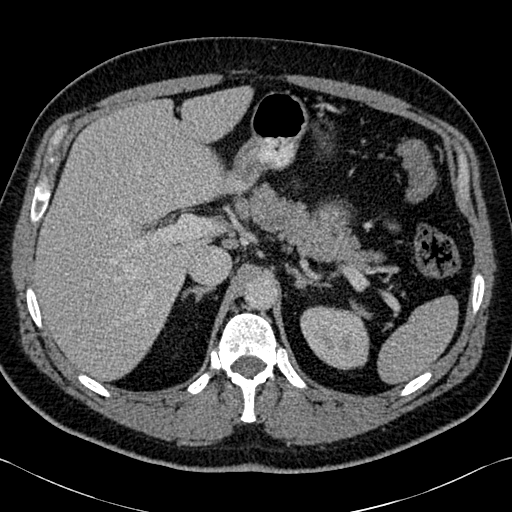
Picture 1: Axial slice of a contrast-enhanced CT, soft-tissue window (W 350, L 50).
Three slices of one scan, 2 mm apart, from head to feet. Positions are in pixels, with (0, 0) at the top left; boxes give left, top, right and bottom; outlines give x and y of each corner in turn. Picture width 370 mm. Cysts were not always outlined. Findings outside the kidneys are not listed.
The left kidney is seen (5.8 × 4.2 cm, averaging 90 HU); <outline>322 306 355 312 368 340 364 364 338 368 314 354 302 333 300 321 303 311</outline>.
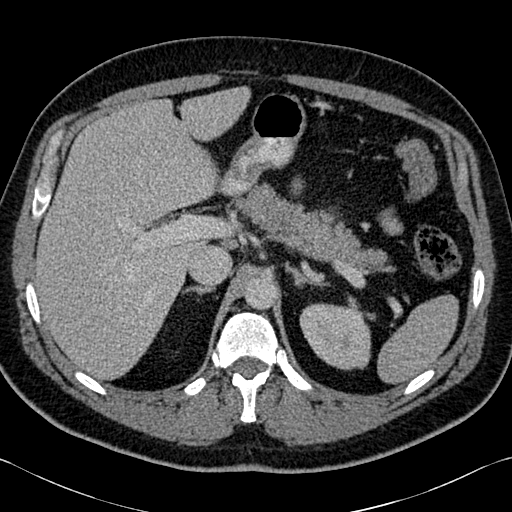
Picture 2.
The left kidney is seen (6.1 × 4.5 cm, averaging 90 HU); <outline>322 303 351 307 360 311 369 332 369 357 366 365 349 369 339 368 315 354 300 326 303 308</outline>.
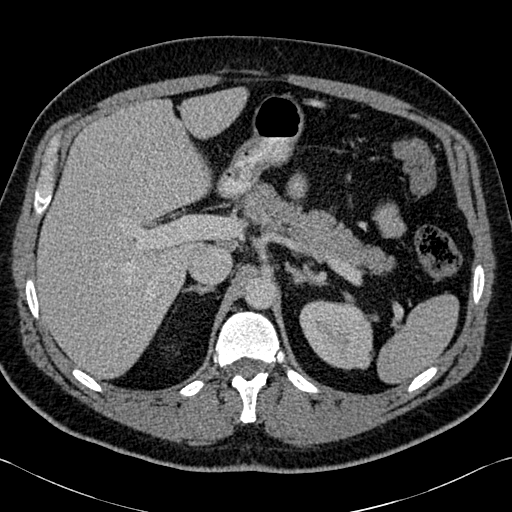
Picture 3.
The left kidney is seen (6.3 × 4.5 cm, about 90 HU); <outline>321 300 350 303 360 308 372 329 372 348 367 353 372 358 368 366 363 368 339 367 319 357 310 347 301 327 300 314 302 307 309 302</outline>. Left renal cyst: 0.6 cm in long axis; <box>368 350 374 357</box>.